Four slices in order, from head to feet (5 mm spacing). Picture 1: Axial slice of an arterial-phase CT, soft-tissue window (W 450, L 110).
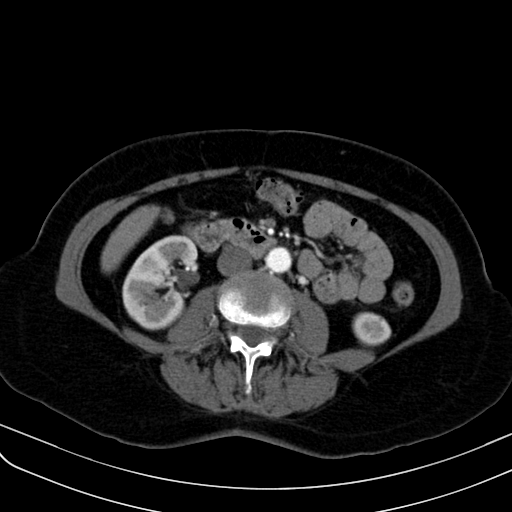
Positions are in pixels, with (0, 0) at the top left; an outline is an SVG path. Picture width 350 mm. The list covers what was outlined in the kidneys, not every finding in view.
FINDINGS:
1. The right kidney is seen (6.9 cm in long axis); outline M172 235L187 237L193 241L198 254L193 277L184 293L182 311L168 326L147 329L128 316L123 304L122 287L126 275L139 253L156 241Z.
2. The picture shows the left kidney, 2.9 × 2.4 cm, mean 150 HU; outline M361 312H370L380 315L386 319L391 328L390 337L380 345H362L355 337L352 330L353 317Z.
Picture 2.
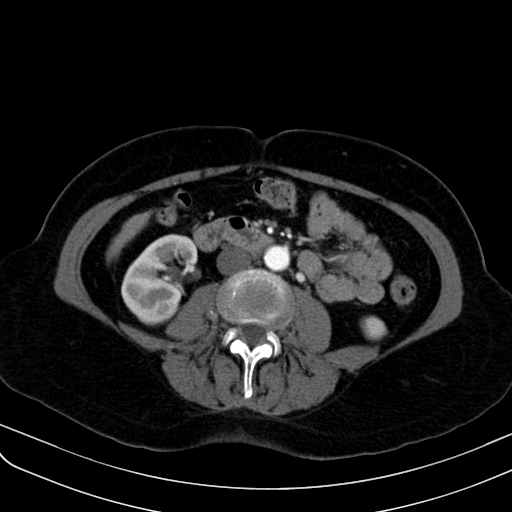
FINDINGS:
1. The picture shows the right kidney, 6.7 cm in long axis; outline M170 234L188 237L196 248L195 269L191 278L183 280V293L176 312L158 324L141 322L126 307L121 293L122 281L129 264L159 237Z.
2. The left kidney is seen (2.0 × 1.6 cm, mean 130 HU); outline M367 316H374L381 319L386 327L387 331L386 334L382 338L376 340H371L365 338L360 326V322L361 318Z.
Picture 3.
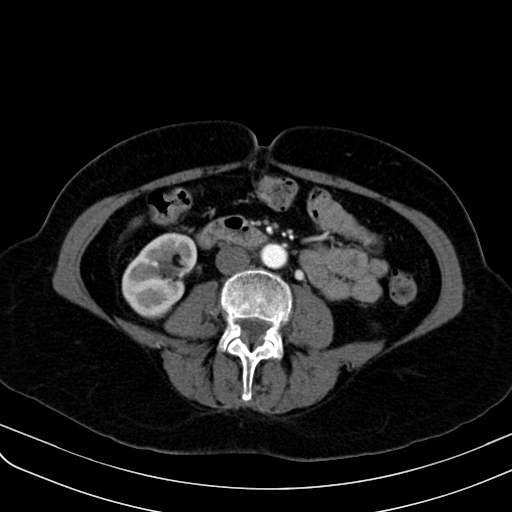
FINDINGS: The right kidney is seen (6.4 × 4.3 cm); outline M175 233L188 236L194 242L196 259L193 270L183 280L184 288L179 301L164 316L148 318L138 315L127 304L122 292V276L127 265L148 242L160 235Z.
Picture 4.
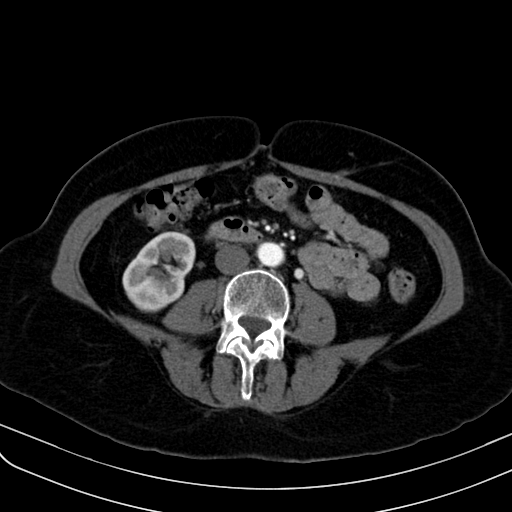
FINDINGS: Right kidney: 6.1 × 4.3 cm; outline M165 231H176L187 235L193 241L195 254L192 268L184 276L181 296L158 311H141L129 300L123 287L122 276L128 262L148 240Z.